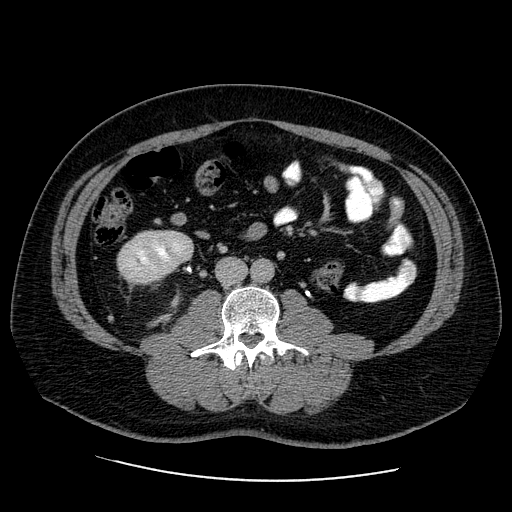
Picture 1: Axial slice of a contrast-enhanced CT (delayed phase), soft-tissue window (W 360, L 60).
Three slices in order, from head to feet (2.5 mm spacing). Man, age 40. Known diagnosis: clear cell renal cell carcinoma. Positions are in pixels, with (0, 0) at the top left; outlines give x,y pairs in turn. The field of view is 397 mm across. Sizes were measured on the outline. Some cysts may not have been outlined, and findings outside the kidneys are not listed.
- Right kidney: 6.3 × 4.2 cm, averaging 130 HU; outline (171,229,191,238,193,246,191,259,179,265,162,280,149,284,133,284,119,275,116,265,117,253,140,231)
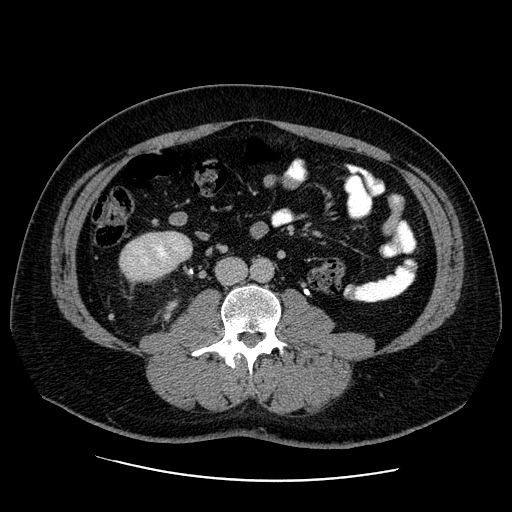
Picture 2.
- Right kidney: 6.1 cm in long axis, averaging 130 HU; outline (173,230,183,233,191,240,192,250,190,258,161,279,149,282,131,282,120,272,118,259,120,251,127,242,142,233)
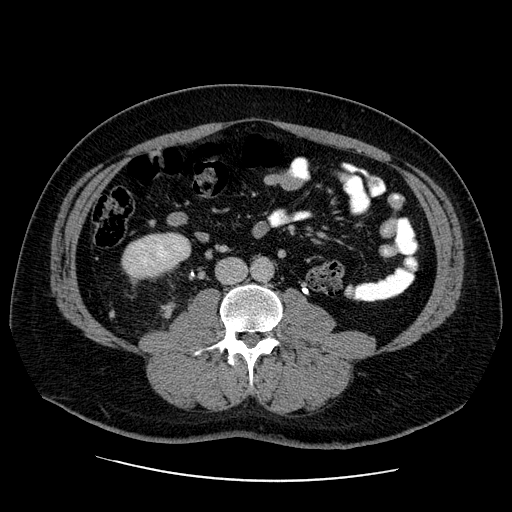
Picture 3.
- Right kidney: 5.7 cm in long axis, about 130 HU; outline (175,232,189,240,191,250,189,257,172,271,156,278,131,279,122,269,123,252,138,238,152,233)